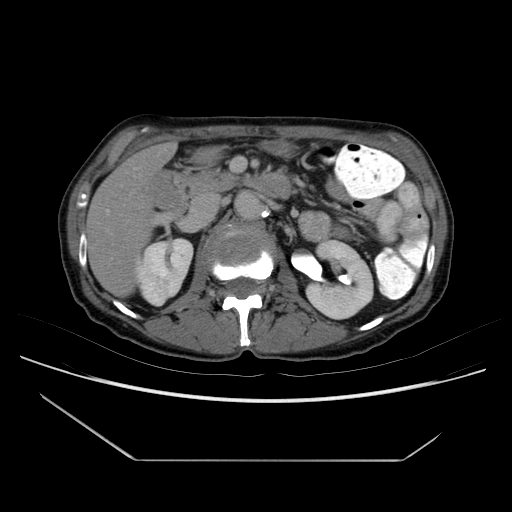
Contrast-enhanced CT, axial slice, soft-tissue window (W 450, L 110).
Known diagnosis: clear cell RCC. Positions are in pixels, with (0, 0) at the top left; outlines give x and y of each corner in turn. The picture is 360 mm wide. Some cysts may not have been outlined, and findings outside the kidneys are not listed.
The right kidney is seen (53 × 36 mm, mean 195 HU); <outline>167 235 185 238 193 248 187 274 173 297 162 305 152 305 140 293 135 273 136 261 152 241</outline>. The left kidney is seen (57 mm in long axis, mean 195 HU); <outline>328 240 351 246 366 262 372 278 371 300 347 318 327 317 309 302 306 295 306 287 318 261 323 277 328 282 336 282 329 263 320 259 316 253 317 245</outline>.